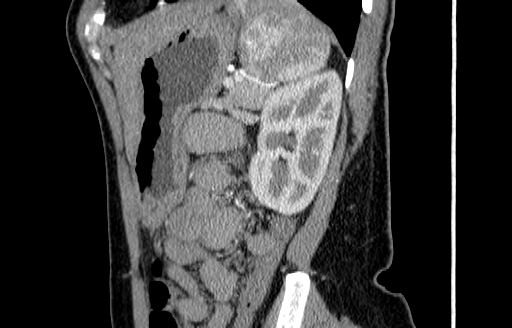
Arterial-phase CT, sagittal reformat, soft-tissue window (W 350, L 50).
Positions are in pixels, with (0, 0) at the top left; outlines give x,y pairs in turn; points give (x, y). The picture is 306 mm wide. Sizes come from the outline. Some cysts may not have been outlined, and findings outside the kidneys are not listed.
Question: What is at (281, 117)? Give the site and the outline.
Answer: Left kidney, 92 × 48 mm; outline (324,71,335,71,341,87,340,109,328,164,313,199,303,210,294,214,282,214,267,208,257,201,250,182,251,160,257,151,263,103,273,90,306,81).